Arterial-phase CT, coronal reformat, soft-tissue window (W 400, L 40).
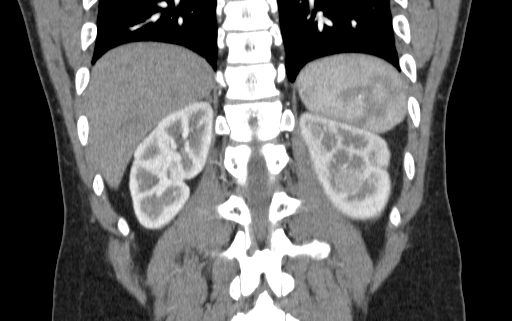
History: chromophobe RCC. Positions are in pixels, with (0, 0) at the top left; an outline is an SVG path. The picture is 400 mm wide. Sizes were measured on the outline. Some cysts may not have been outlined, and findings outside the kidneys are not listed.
Right kidney: 110 mm in long axis; outline M207 102L213 112L212 136L203 168L194 177L185 180L188 196L174 218L159 229L146 228L135 214L129 186L134 152L165 116L189 104Z. The left kidney is seen (101 × 61 mm); outline M305 111L378 134L387 142L390 152L388 171L391 191L384 210L377 218L367 220L349 218L328 199L314 172L301 136L299 119Z. The outer part of the tumor in the left kidney is seen (24 mm in long axis); outline M354 170L361 176V190L354 193L338 191L333 183L334 175L342 171Z.